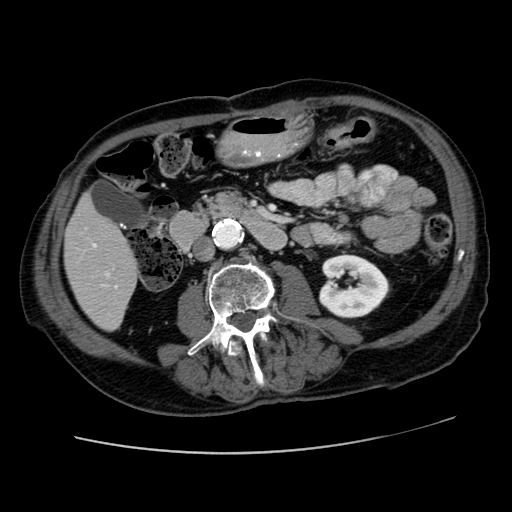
Picture 1: Axial slice of a contrast-enhanced CT, soft-tissue window (W 450, L 110).
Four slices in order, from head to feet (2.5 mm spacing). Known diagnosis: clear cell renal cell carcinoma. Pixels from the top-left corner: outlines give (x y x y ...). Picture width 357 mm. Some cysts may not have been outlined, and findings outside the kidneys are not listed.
[{"finding": "left kidney", "details": "5.0 × 4.4 cm", "outline": "(340 255 352 255 367 260 379 268 386 279 387 289 378 307 364 315 348 317 333 313 319 300 319 294 327 281 323 270 327 259)"}]
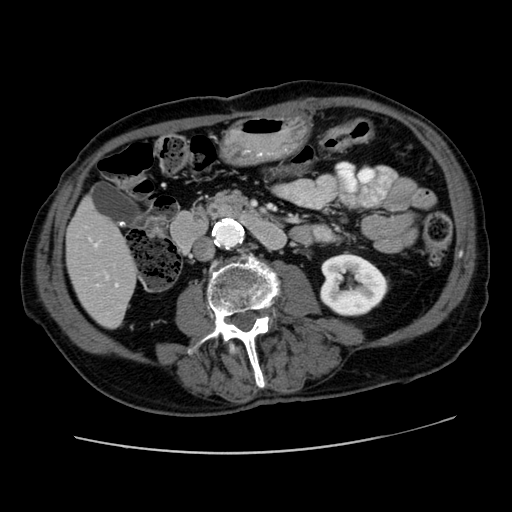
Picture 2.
[{"finding": "left kidney", "details": "4.8 × 4.2 cm", "outline": "(339 255 354 255 371 262 383 275 386 283 386 290 381 301 367 312 360 314 346 315 331 310 320 297 320 289 325 280 322 266 327 259)"}]
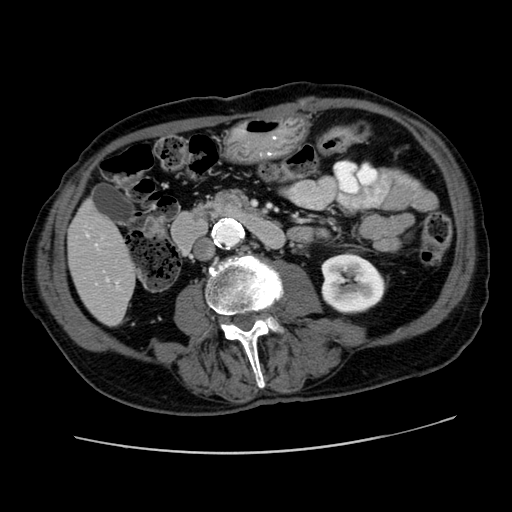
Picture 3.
[{"finding": "left kidney", "details": "4.8 × 4.0 cm", "outline": "(346 254 358 256 370 262 383 280 384 287 381 299 361 311 345 312 331 306 325 300 322 291 324 276 322 267 326 259)"}]
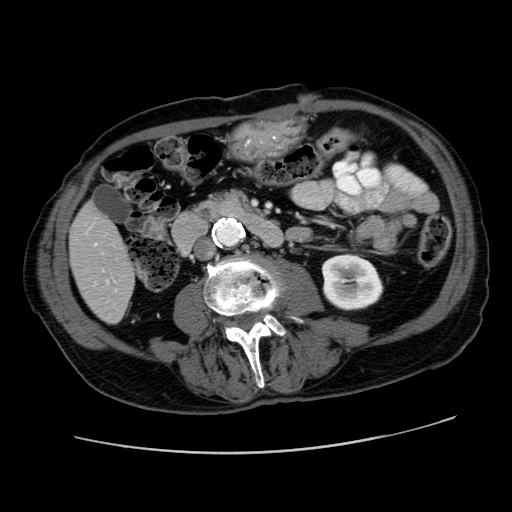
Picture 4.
[{"finding": "left kidney", "details": "4.6 × 3.9 cm", "outline": "(339 255 353 255 369 261 377 271 382 285 379 298 363 308 344 309 336 306 324 293 322 269 324 261)"}]